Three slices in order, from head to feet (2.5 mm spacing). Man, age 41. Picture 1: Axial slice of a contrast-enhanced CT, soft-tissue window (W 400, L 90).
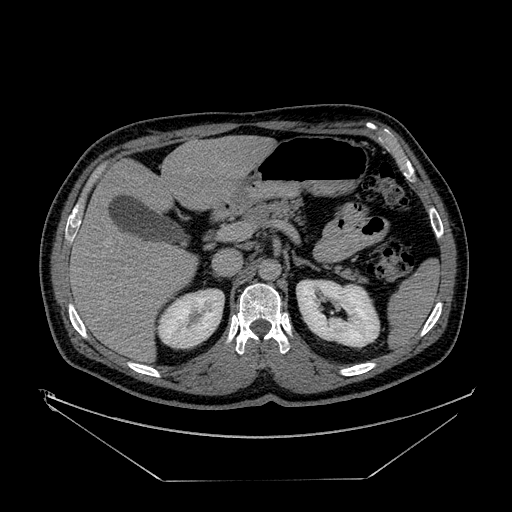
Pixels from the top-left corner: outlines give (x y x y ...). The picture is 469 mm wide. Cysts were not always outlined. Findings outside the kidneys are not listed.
FINDINGS:
1. The right kidney is seen (73 × 48 mm, about 160 HU); outline (207 288 218 288 223 291 222 317 214 332 205 341 189 349 174 349 161 341 157 333 158 319 165 307 179 296).
2. The picture shows the left kidney, 89 × 60 mm, about 165 HU; outline (303 279 325 279 341 285 353 283 363 287 372 299 380 324 375 340 362 347 353 347 325 340 314 334 301 317 296 299 296 283).
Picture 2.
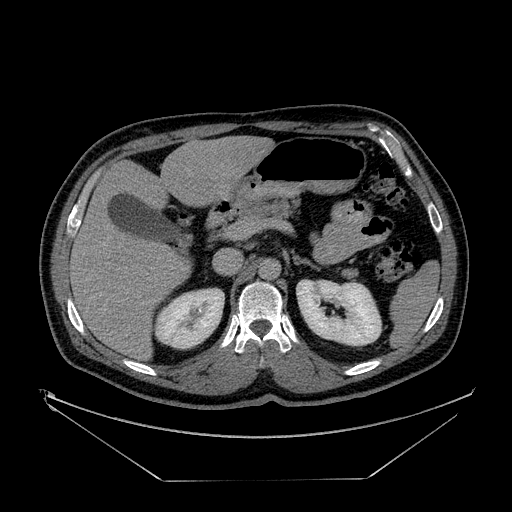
FINDINGS:
1. The picture shows the right kidney, 76 mm in long axis, averaging 155 HU; outline (208 287 217 287 223 291 222 316 217 327 205 341 185 350 174 349 157 341 155 335 156 316 175 297 183 292).
2. Left kidney: 91 mm in long axis, averaging 165 HU; outline (306 278 363 284 377 305 381 319 380 335 371 343 353 346 314 334 301 315 296 299 296 284).
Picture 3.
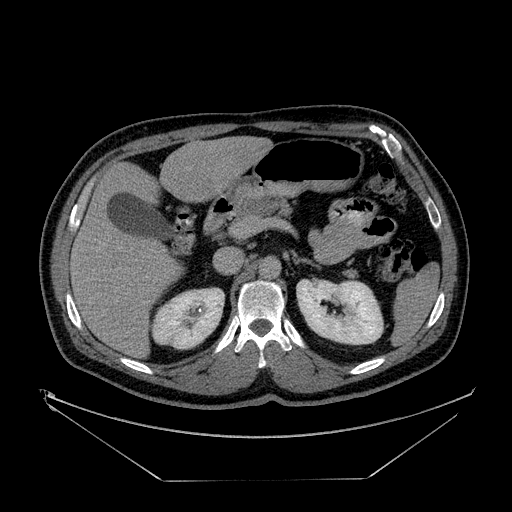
FINDINGS:
1. The right kidney is seen (79 × 50 mm, averaging 150 HU); outline (218 287 223 291 222 316 214 331 200 344 190 349 179 350 170 345 160 345 154 341 152 336 153 319 156 311 165 302 179 293 192 289).
2. Left kidney: 92 mm in long axis, averaging 165 HU; outline (303 278 325 279 334 283 354 280 365 283 372 291 381 311 381 336 376 341 362 345 343 344 319 336 307 325 299 309 296 284).